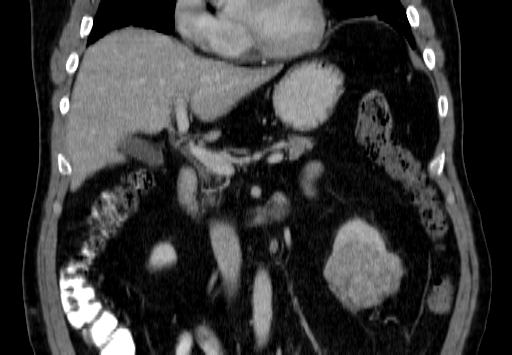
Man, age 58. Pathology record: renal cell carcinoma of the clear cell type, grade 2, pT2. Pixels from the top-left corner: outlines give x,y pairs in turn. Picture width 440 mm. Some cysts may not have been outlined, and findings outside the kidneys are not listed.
The right kidney is seen (27 × 22 mm, about 135 HU); outline (161,242,168,242,174,248,176,258,171,264,155,269,150,266,149,256,155,245). The picture shows the left kidney, 46 × 24 mm, mean 130 HU; outline (356,216,365,219,379,229,386,248,376,249,368,243,352,241,334,249,333,243,339,226,347,219). The picture shows a left renal mass, 70 × 62 mm, about 85 HU; outline (356,242,368,244,376,250,396,253,404,269,399,287,391,296,384,297,378,305,362,307,352,313,344,307,328,287,323,272,327,259,333,251,343,245).
Coronal reformat of a contrast-enhanced CT (venous phase), soft-tissue window (W 400, L 90).